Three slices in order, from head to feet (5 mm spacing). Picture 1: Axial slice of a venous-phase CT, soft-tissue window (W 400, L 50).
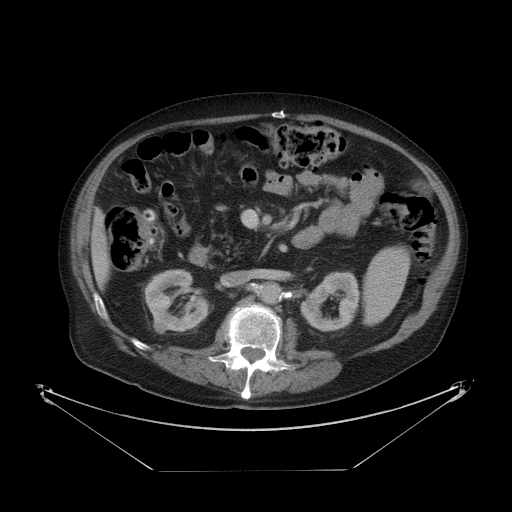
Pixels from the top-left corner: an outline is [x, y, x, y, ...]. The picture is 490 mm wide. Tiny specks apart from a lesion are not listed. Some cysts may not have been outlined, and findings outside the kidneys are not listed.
The picture shows the right kidney, 6.6 cm in long axis; outline [166, 270, 190, 272, 192, 286, 200, 289, 209, 304, 204, 320, 185, 331, 168, 329, 169, 323, 164, 318, 154, 320, 145, 300, 144, 291, 151, 278]. The picture shows the left kidney, 6.4 cm in long axis; outline [332, 272, 353, 274, 359, 290, 359, 299, 350, 324, 333, 331, 321, 331, 309, 325, 300, 310, 301, 303, 325, 275].
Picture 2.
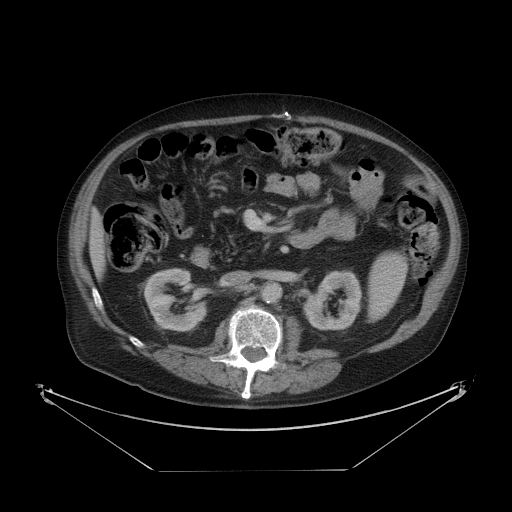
The picture shows the right kidney, 6.6 × 5.8 cm; outline [173, 268, 189, 271, 199, 300, 205, 304, 206, 312, 203, 320, 186, 331, 164, 328, 155, 322, 144, 296, 147, 279, 152, 274]. Left kidney: 6.5 × 4.9 cm; outline [335, 270, 349, 270, 358, 280, 361, 292, 360, 310, 352, 324, 338, 330, 321, 330, 314, 327, 303, 312, 303, 303, 316, 291, 326, 274].
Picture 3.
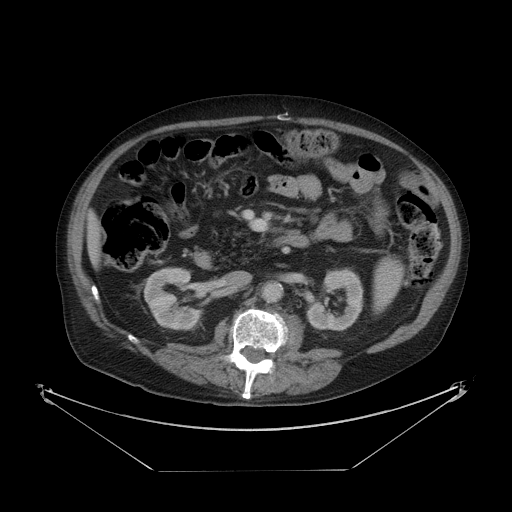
Right kidney: 6.5 cm in long axis; outline [166, 267, 178, 267, 189, 271, 193, 289, 181, 291, 175, 284, 167, 284, 164, 289, 179, 300, 188, 293, 195, 293, 196, 298, 178, 305, 201, 309, 201, 316, 193, 327, 185, 330, 158, 324, 144, 297, 147, 278, 153, 272]. The left kidney is seen (6.6 × 4.6 cm); outline [343, 268, 352, 270, 359, 277, 363, 290, 363, 304, 356, 321, 342, 330, 314, 327, 307, 318, 307, 309, 314, 297, 319, 295, 327, 270].